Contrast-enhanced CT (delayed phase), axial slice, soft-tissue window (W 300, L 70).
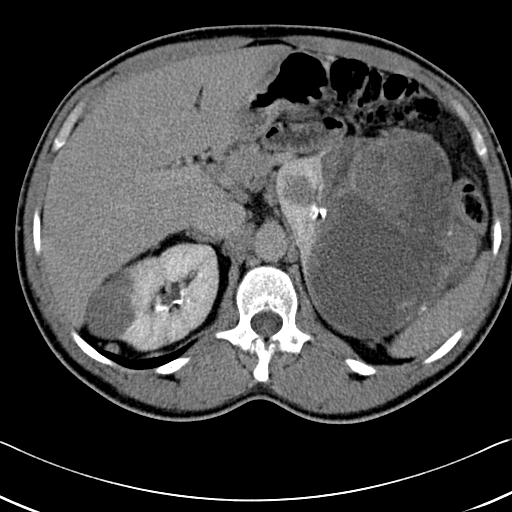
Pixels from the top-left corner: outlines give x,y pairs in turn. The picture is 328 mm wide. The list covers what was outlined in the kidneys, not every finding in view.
| Finding | Details | Position |
|---|---|---|
| Right kidney | 8.3 × 5.9 cm | outline (180,243,204,243,211,246,217,257,218,285,212,306,203,322,183,338,154,350,138,350,119,338,135,322,140,306,135,277,124,267,145,257,158,256,167,248) |
| Left kidney (part 1 of 2) | – | outline (317,154,320,156,321,179,311,176,301,170,290,170,282,173,279,183,277,184,277,178,279,176,280,168,287,161,299,157,315,156) |
| Left kidney (part 2 of 2) | about 125 HU | outline (322,185,326,214,316,222,308,252,302,261,299,249,281,210,280,201,299,208,309,207,319,198,320,188) |
| Mass in the left kidney | 14.0 × 13.4 cm, averaging 35 HU | outline (393,129,427,133,445,152,450,165,452,185,459,191,465,217,479,238,477,252,465,274,442,290,436,299,426,305,404,326,378,338,359,338,343,334,324,320,312,302,302,264,309,252,315,226,327,214,322,185,319,187,319,198,308,207,289,205,279,200,277,196,277,185,282,173,289,171,301,171,321,179,322,165,318,153,346,139,376,138,385,131) |
The mass in the left kidney proved to be papillary RCC.